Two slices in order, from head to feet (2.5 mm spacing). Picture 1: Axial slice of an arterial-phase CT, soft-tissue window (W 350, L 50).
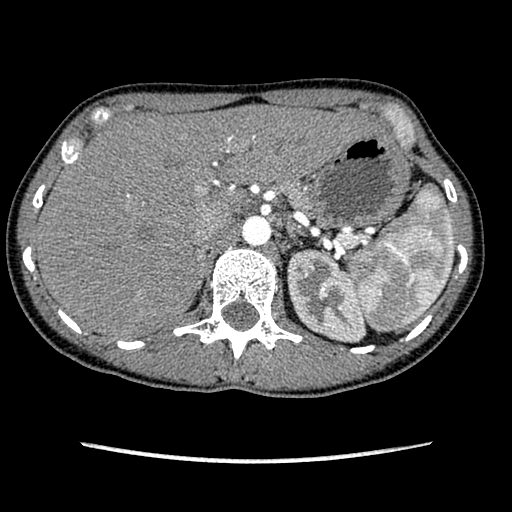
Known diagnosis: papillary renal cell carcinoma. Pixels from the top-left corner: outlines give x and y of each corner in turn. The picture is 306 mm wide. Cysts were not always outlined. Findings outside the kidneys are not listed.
- Left kidney: 65 mm in long axis; <outline>306 250 324 252 352 280 365 330 359 341 329 338 311 330 299 319 287 280 287 267 295 253</outline>
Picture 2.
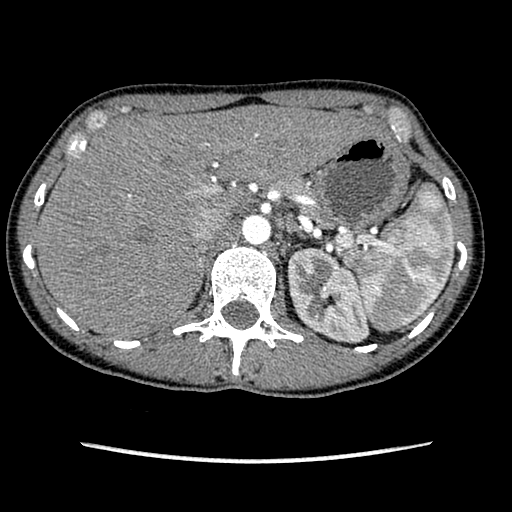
- Left kidney: 67 × 41 mm; <outline>305 248 318 248 352 273 368 327 365 338 353 343 332 339 302 321 291 298 287 274 290 258 294 252</outline>